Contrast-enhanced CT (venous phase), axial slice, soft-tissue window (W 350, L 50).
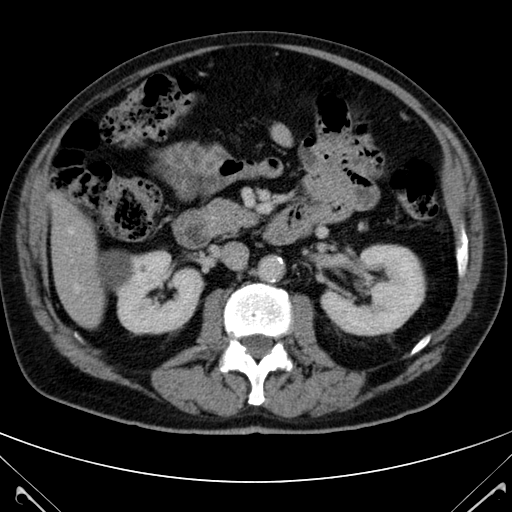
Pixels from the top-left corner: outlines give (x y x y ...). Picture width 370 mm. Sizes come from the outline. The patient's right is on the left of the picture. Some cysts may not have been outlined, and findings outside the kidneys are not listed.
- Cyst in the middle part of the right kidney: 32 × 30 mm, about 5 HU; outline (115 250 126 252 132 256 135 273 129 283 117 291 105 291 96 275 95 260 100 252)
- Right kidney: 69 × 64 mm, mean 105 HU; outline (165 250 175 263 175 269 188 267 200 272 203 286 192 316 179 329 156 334 135 334 118 319 115 292 129 283 135 273 132 254)
- Left kidney: 78 × 65 mm; outline (377 244 393 244 408 248 418 258 426 281 426 291 418 309 400 328 390 333 358 335 338 329 321 305 321 297 328 283 333 282 356 297 357 305 368 304 369 296 361 295 354 284 357 276 347 269 351 260 362 249)